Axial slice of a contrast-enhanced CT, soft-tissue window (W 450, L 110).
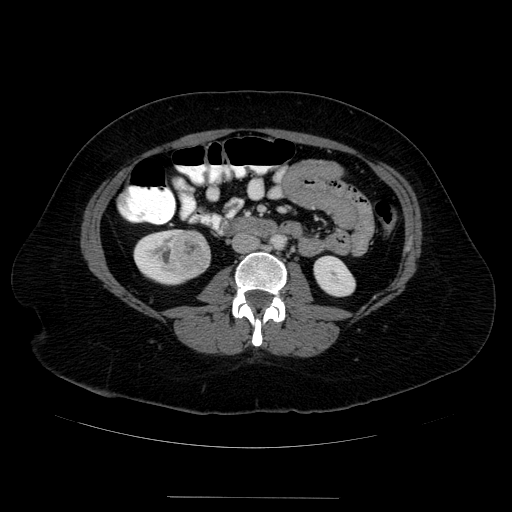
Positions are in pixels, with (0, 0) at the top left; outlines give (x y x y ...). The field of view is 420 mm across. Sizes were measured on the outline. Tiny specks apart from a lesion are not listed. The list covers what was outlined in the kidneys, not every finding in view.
FINDINGS:
1. Right kidney: outline (181 230 167 243 162 257 171 271 181 278 190 279 180 284 167 285 145 278 134 261 134 247 136 242 154 232).
2. Region outlined for the tumor in the lower pole of the right kidney: outline (182 230 195 230 199 232 207 241 210 251 210 260 206 270 190 278 181 277 172 271 163 258 163 253 166 249 169 241).
3. Left kidney: 4.1 × 2.9 cm; outline (330 255 344 262 355 279 356 286 354 292 345 296 334 296 326 293 315 280 313 268 315 260 322 256).
IMPRESSION: Tissue diagnosis of the tumor in the lower pole of the right kidney: renal cell carcinoma of the clear cell type.